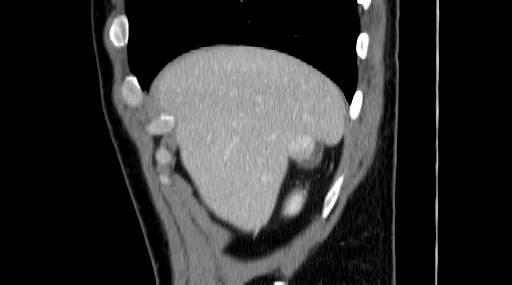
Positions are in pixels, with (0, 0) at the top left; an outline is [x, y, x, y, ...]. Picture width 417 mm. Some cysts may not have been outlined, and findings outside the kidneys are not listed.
The picture shows the right kidney, 2.5 × 1.3 cm; outline [297, 190, 305, 190, 304, 198, 299, 210, 293, 214, 284, 213, 284, 208, 289, 196]. Region outlined for the tumor in the right kidney: outline [297, 135, 308, 135, 315, 141, 321, 142, 321, 152, 318, 164, 311, 168, 301, 167, 289, 155, 287, 144, 291, 138].
Tissue diagnosis of the tumor in the right kidney: renal cell carcinoma of the clear cell type.
Sagittal reformat of a contrast-enhanced CT, soft-tissue window.